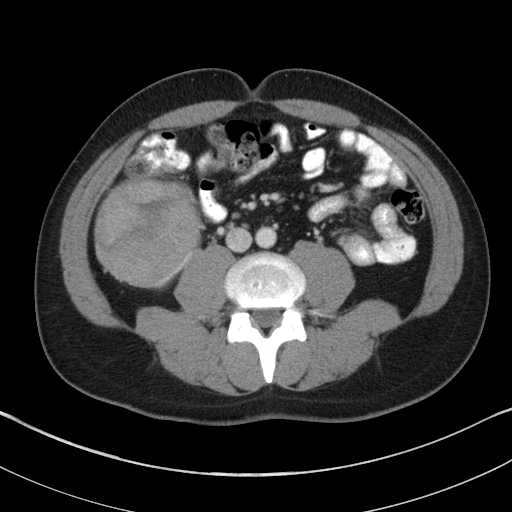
Picture 1: Contrast-enhanced CT (venous phase), axial slice, soft-tissue window (W 400, L 50).
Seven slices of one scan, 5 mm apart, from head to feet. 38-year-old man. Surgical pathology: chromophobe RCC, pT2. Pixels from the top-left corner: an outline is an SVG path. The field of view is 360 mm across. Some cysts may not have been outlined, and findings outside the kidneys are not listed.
| Finding | Details | Position |
|---|---|---|
| Tumor in the right kidney | 84 × 74 mm, mean 70 HU | outline M156 179L185 183L194 197L202 222L199 232L201 241L190 259L175 275L157 287H141L120 282L103 269L96 255L94 230L98 208L109 190L126 180Z |
| Right kidney | – | outline M178 272L171 281L164 286L158 288L165 280Z |
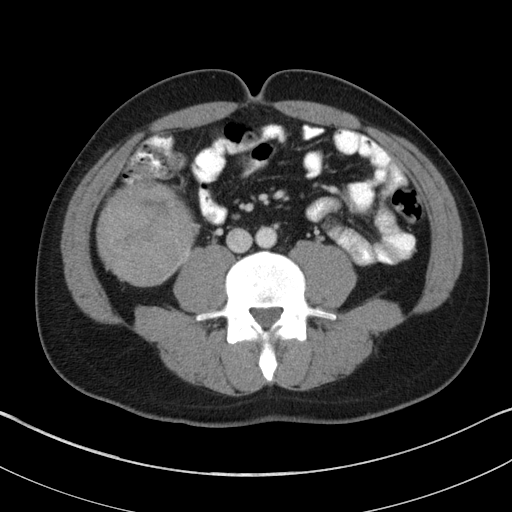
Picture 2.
- Tumor in the right kidney: 75 × 69 mm, averaging 75 HU; outline M156 182L174 189L189 209L197 225V232L186 260L160 284L136 286L120 281L106 269L98 252L96 228L107 198L115 190Z
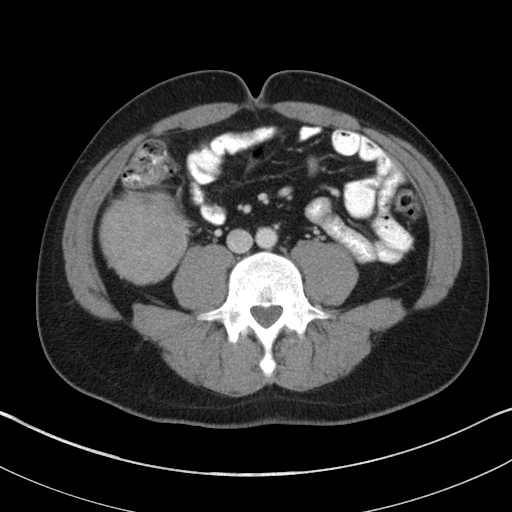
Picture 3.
- Tumor in the right kidney: 68 × 64 mm, about 75 HU; outline M128 192H162L169 195L188 222L185 251L176 267L154 283L135 284L119 277L109 266L102 251L99 230L102 216L112 200Z
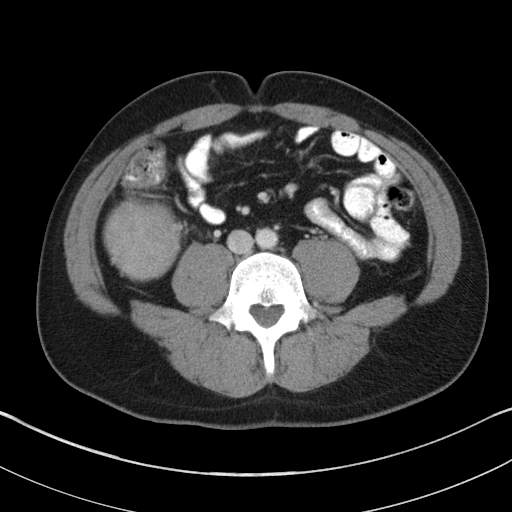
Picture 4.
- Tumor in the right kidney: 60 × 55 mm, averaging 80 HU; outline M138 199L143 203L164 204L170 208L181 225L180 247L172 266L162 275L147 281H133L120 273L104 245L103 228L108 215L124 200Z
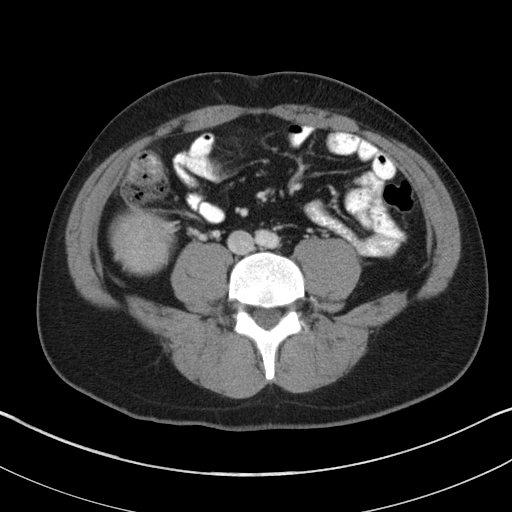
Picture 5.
- Edge of the tumor in the right kidney: 49 × 46 mm; outline M131 208L156 212L173 225L175 239L173 248L163 268L150 274L139 275L124 270L122 263L115 259L110 242V228L118 214Z
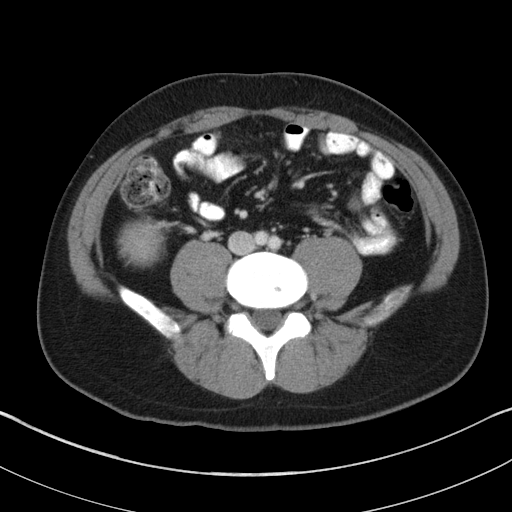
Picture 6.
- Edge of the tumor in the right kidney: 35 mm in long axis; outline M145 218L154 221L157 227L161 230L163 237V249L158 259L148 266L135 265L120 255L118 239L120 231L126 223Z
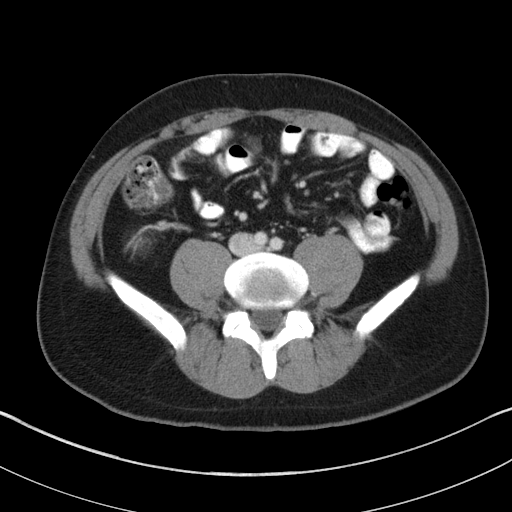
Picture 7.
- Edge of the tumor in the right kidney: 11 × 6 mm; outline M140 238H144L147 240L141 247H134L133 245L135 240Z